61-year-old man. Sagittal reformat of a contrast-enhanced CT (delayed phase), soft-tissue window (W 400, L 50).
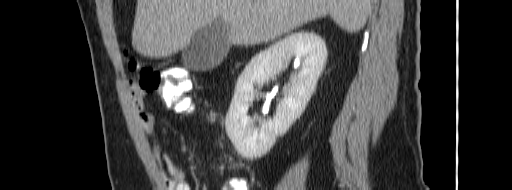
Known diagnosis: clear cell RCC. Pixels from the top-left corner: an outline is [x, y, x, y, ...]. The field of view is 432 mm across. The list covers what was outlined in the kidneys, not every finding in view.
The picture shows the right kidney, mean 150 HU; outline [312, 30, 321, 36, 327, 51, 326, 61, 314, 93, 299, 117, 283, 135, 278, 137, 267, 153, 255, 159, 245, 159, 237, 153, 228, 138, 225, 126, 225, 116, 237, 78, 247, 63, 259, 51, 289, 33].